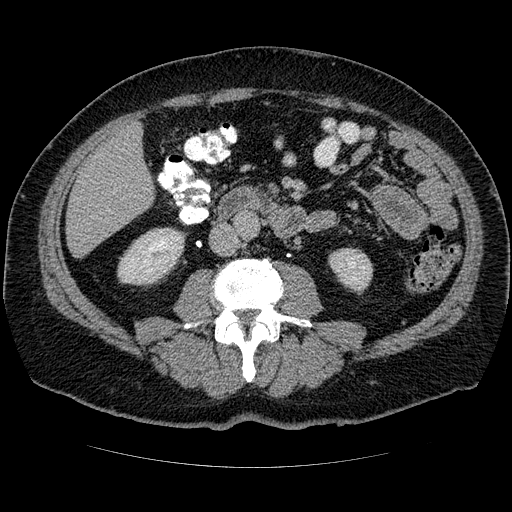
Picture 1: Axial slice of a delayed-phase CT, soft-tissue window (W 350, L 50).
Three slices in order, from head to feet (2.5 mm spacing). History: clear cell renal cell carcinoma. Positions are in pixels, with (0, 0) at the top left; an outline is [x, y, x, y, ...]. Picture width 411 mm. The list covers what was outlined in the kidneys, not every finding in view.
FINDINGS:
1. Right kidney: 65 × 39 mm, averaging 120 HU; outline [165, 227, 176, 229, 185, 235, 184, 246, 178, 262, 163, 279, 148, 285, 121, 283, 117, 274, 120, 258, 140, 235, 153, 228].
2. The picture shows the left kidney, 41 × 31 mm, mean 110 HU; outline [350, 248, 360, 249, 367, 255, 372, 264, 373, 269, 369, 284, 363, 292, 359, 293, 351, 291, 337, 281, 328, 262, 328, 257, 331, 252, 337, 249].
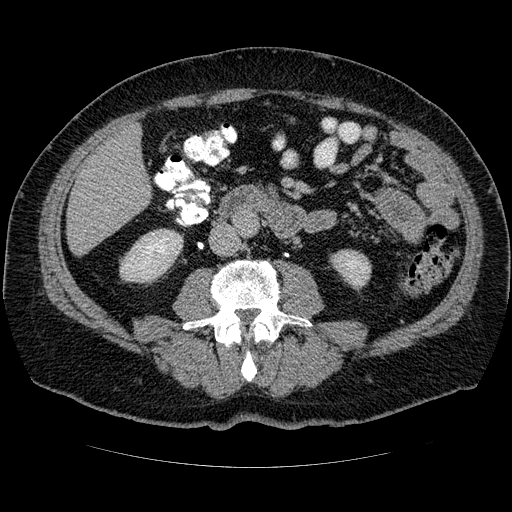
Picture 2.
FINDINGS:
1. The right kidney is seen (61 × 37 mm, mean 120 HU); outline [160, 228, 172, 229, 182, 235, 182, 249, 163, 277, 148, 284, 121, 281, 119, 274, 121, 258, 140, 235].
2. The picture shows the left kidney, 38 × 27 mm, mean 105 HU; outline [341, 249, 361, 251, 371, 265, 371, 273, 367, 284, 359, 290, 352, 289, 338, 276, 329, 260, 331, 254].
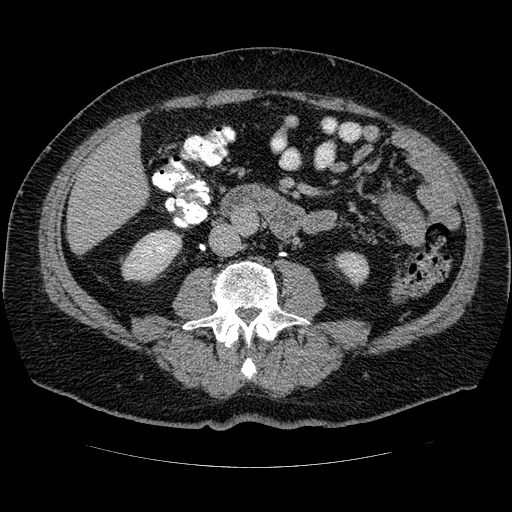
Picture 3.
FINDINGS:
1. The picture shows the right kidney, 58 × 33 mm, averaging 120 HU; outline [161, 229, 171, 230, 180, 235, 182, 244, 179, 252, 156, 278, 143, 282, 125, 280, 122, 277, 121, 262, 144, 235].
2. The left kidney is seen (32 × 23 mm, about 95 HU); outline [348, 250, 364, 255, 369, 266, 369, 272, 363, 284, 357, 287, 352, 285, 335, 268, 334, 258, 336, 253].